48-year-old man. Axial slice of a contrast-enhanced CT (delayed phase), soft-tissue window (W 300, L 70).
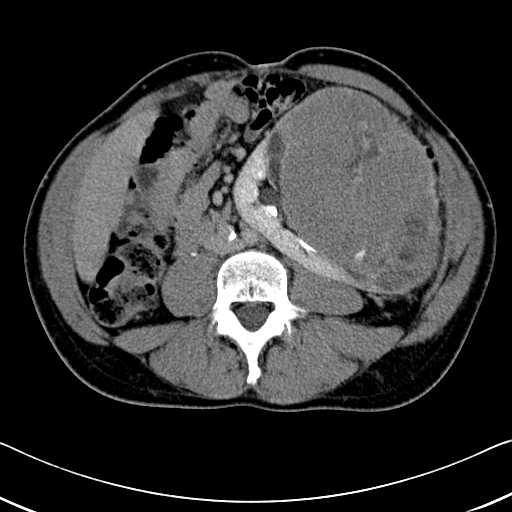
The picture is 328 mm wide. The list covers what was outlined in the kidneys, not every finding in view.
Left kidney. A mass in the left kidney is seen (143 × 101 mm).
Tissue diagnosis of the mass in the left kidney: papillary RCC.